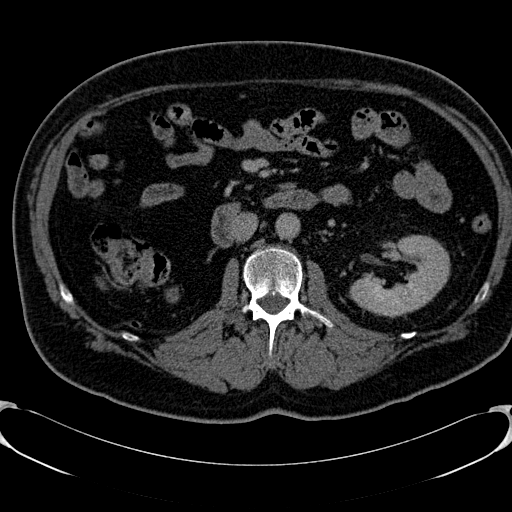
Picture 1: Venous-phase CT, axial slice, soft-tissue window.
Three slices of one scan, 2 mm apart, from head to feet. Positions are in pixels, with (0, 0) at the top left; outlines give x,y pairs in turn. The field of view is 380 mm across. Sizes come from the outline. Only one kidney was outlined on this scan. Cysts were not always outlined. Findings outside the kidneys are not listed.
The picture shows the left kidney (part 1 of 2), outline (371,258,374,258,384,264,380,265,369,261). The picture shows the left kidney (part 2 of 2), outline (422,234,436,239,446,249,450,261,449,277,433,299,417,309,392,317,363,309,350,296,353,283,365,273,372,272,385,279,384,287,390,288,395,283,405,283,404,275,415,270,412,263,382,257,380,244,385,240,395,243,402,236).
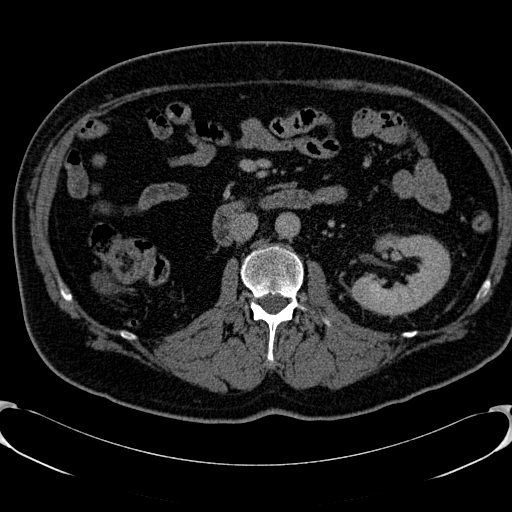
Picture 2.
The left kidney (part 1 of 2) is seen; outline (372,256,390,266,388,267,370,262,369,259). The left kidney (part 2 of 2) is seen; outline (387,233,432,236,446,248,451,265,447,281,432,298,414,310,391,316,364,308,352,298,350,292,354,282,365,273,373,273,385,279,384,287,389,288,395,282,406,283,405,275,416,271,418,260,414,257,396,261,382,258,374,247,379,236).
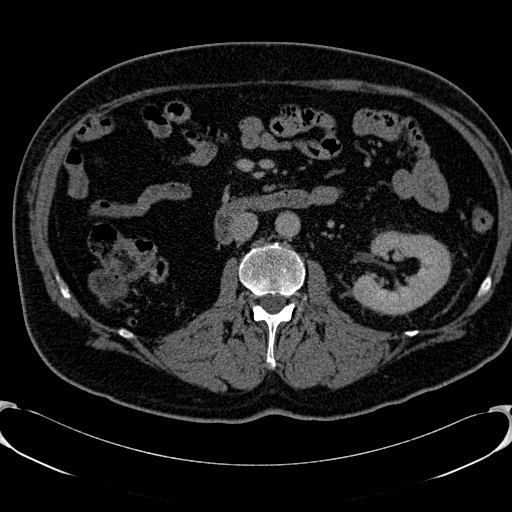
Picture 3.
The left kidney is seen (79 × 63 mm); outline (394,230,430,235,446,246,450,254,451,268,446,283,427,302,405,313,393,315,363,306,352,293,354,283,366,272,375,273,387,280,384,287,391,290,396,280,404,285,403,275,412,274,418,269,417,259,408,257,395,261,391,251,388,260,380,257,377,260,393,266,394,269,368,261,370,246,377,233).